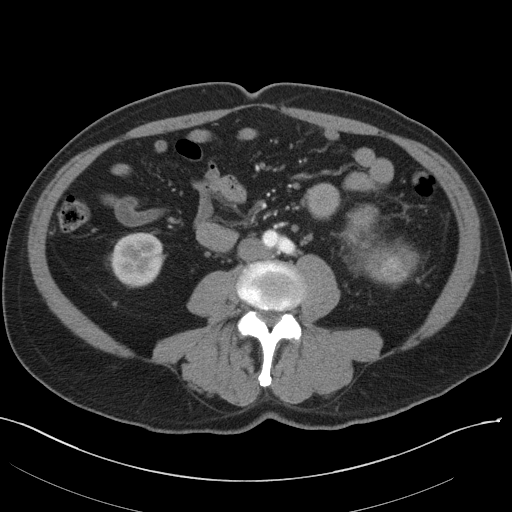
TECHNIQUE: Contrast-enhanced CT, axial slice, soft-tissue window.
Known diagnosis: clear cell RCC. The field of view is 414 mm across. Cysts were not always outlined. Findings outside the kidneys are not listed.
FINDINGS:
1. Right kidney: 4.7 cm in long axis.
2. Tumor in the left kidney: 7.2 cm in long axis.